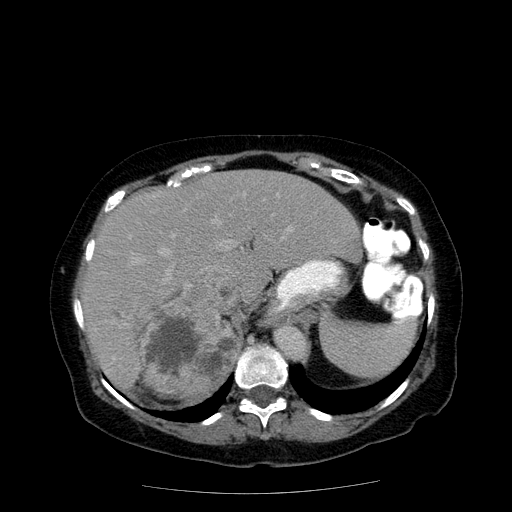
Picture 1: Contrast-enhanced CT (delayed phase), axial slice, soft-tissue window (W 400, L 90).
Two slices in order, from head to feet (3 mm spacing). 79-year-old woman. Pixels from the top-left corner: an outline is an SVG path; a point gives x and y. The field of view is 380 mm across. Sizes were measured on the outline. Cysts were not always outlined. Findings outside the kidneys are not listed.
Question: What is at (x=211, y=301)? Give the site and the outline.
Answer: Mass in the right kidney, 10.2 × 7.9 cm, about 80 HU; outline M214 271L227 275L236 282L239 293L236 307L231 313L222 316L229 322L241 342V348L231 371L216 389L203 397L174 398L157 394L146 381L147 365L139 343L141 328L137 322L144 310L176 296L183 282L200 272Z.
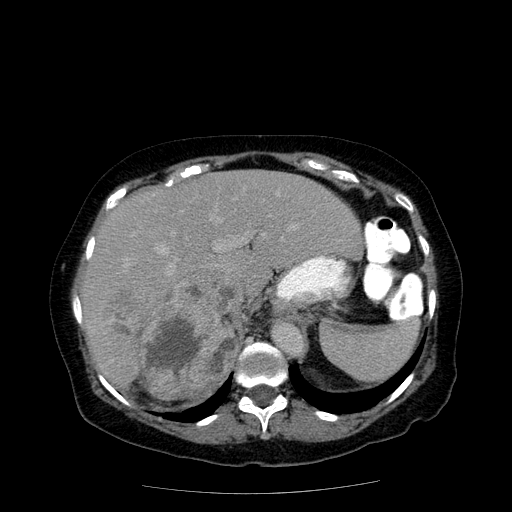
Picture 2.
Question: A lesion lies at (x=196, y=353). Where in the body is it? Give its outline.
Answer: Mass in the right kidney, 10.7 × 8.6 cm, about 85 HU; outline M216 268L228 273L241 283L244 296L238 312L227 317L239 346L231 369L220 385L204 396L168 400L157 398L149 390L146 368L139 355L134 335L127 327L132 309L141 305L153 304L167 299L170 295L175 283L201 269Z.
Pathology of the mass in the right kidney: renal cell carcinoma of the clear cell type.